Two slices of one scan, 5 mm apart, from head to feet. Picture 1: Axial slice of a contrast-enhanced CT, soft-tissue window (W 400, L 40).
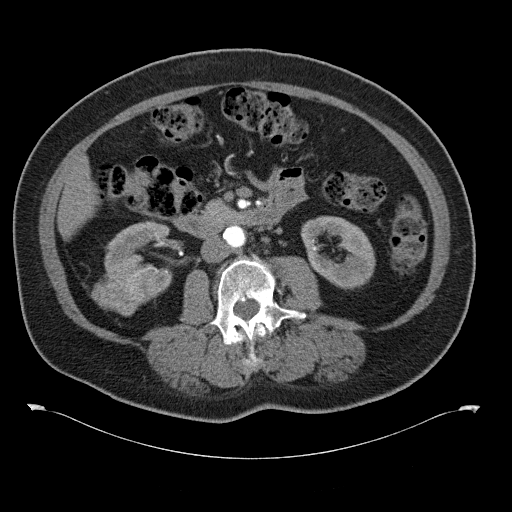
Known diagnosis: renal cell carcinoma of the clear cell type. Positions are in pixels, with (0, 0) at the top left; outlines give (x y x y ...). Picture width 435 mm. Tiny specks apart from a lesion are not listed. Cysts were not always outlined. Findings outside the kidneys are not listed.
- Right renal mass: 4.6 × 3.2 cm, averaging 55 HU; outline (106 277 126 278 139 285 144 297 134 312 124 315 103 308 91 295 95 283)
- Right kidney: mean 55 HU; outline (151 221 169 227 167 237 173 240 175 248 154 246 152 241 142 250 135 251 142 257 142 263 165 267 167 262 160 255 175 262 169 266 172 275 169 286 140 304 145 295 139 285 126 277 105 277 104 259 106 246 117 233 132 224)
- Left kidney: 7.3 × 5.1 cm, about 55 HU; outline (327 215 340 217 360 228 372 247 375 261 368 281 345 289 316 272 310 264 301 237 302 226 306 221)
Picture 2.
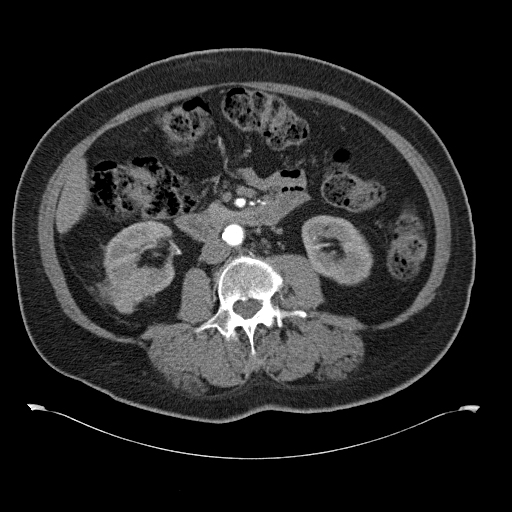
- Right renal mass: 3.8 × 2.6 cm, averaging 45 HU; outline (106 279 111 282 119 281 130 283 139 290 141 297 132 312 120 312 114 305 102 299 100 295 99 284)
- Right kidney: 7.0 × 6.2 cm, about 55 HU; outline (154 221 166 225 171 230 170 238 176 246 176 254 172 258 174 274 167 286 139 302 142 297 140 290 131 283 107 279 103 265 106 245 120 230 134 223)
- Left kidney: 7.1 × 5.0 cm, averaging 55 HU; outline (319 215 329 215 352 224 365 238 372 254 369 275 360 282 345 284 315 271 308 259 302 238 302 226 306 220)